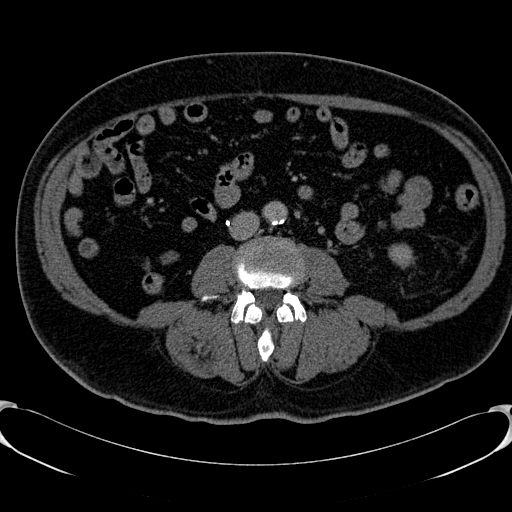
Picture 1: Contrast-enhanced CT (venous phase), axial slice, soft-tissue window (W 450, L 110).
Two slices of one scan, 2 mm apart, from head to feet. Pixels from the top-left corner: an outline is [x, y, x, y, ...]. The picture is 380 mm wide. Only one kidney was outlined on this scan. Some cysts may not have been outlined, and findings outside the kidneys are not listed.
- Left kidney: 22 × 17 mm, about 75 HU; outline [398, 243, 407, 244, 412, 250, 415, 258, 414, 263, 404, 268, 401, 268, 392, 263, 388, 256, 388, 248, 391, 245]
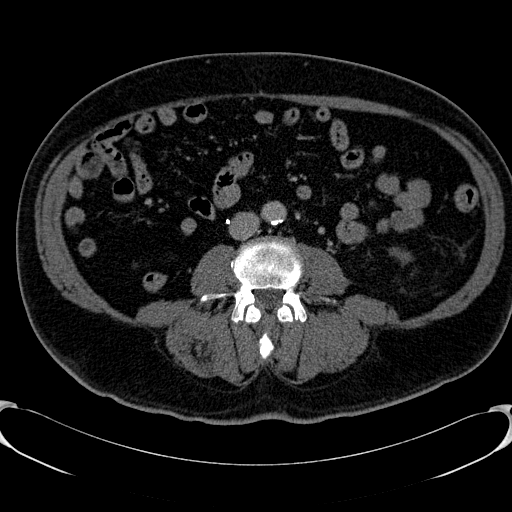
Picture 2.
- Left kidney: averaging 25 HU; outline [393, 248, 397, 248, 409, 253, 411, 259, 403, 264, 400, 260, 391, 255, 390, 251]